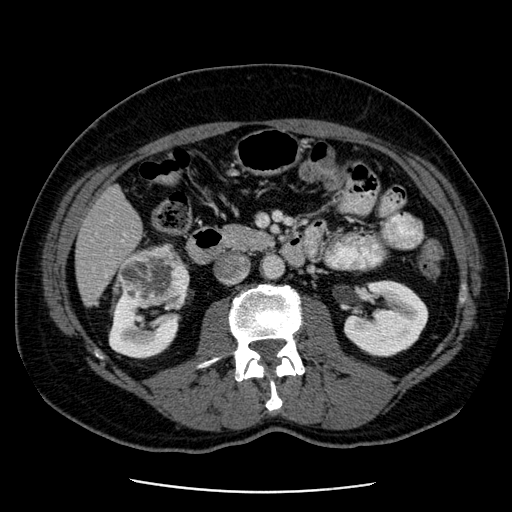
Picture 1: Contrast-enhanced CT, axial slice, soft-tissue window (W 450, L 110).
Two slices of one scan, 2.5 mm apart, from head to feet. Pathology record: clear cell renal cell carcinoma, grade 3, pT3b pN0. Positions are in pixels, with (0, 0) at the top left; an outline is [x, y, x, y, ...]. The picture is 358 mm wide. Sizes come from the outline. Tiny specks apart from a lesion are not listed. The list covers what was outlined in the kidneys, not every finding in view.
Right kidney: outline [188, 285, 186, 303, 177, 311, 180, 319, 176, 336, 165, 350, 157, 355, 136, 358, 120, 354, 110, 348, 108, 335, 119, 295, 134, 307, 148, 308, 139, 311, 144, 313, 147, 322, 154, 316, 150, 311, 156, 310, 161, 314, 165, 312, 161, 305, 180, 295]. Mass in the right kidney: 52 × 42 mm, averaging 120 HU; outline [165, 243, 170, 245, 188, 271, 186, 289, 160, 305, 143, 307, 131, 305, 121, 295, 116, 280, 120, 264, 137, 250]. Left kidney: 61 × 54 mm; outline [383, 280, 407, 286, 423, 300, 427, 310, 426, 323, 417, 340, 408, 349, 388, 356, 373, 355, 361, 350, 344, 332, 345, 320, 353, 307, 359, 307, 361, 312, 369, 317, 375, 310, 385, 307, 383, 298, 376, 297, 368, 288, 369, 283].
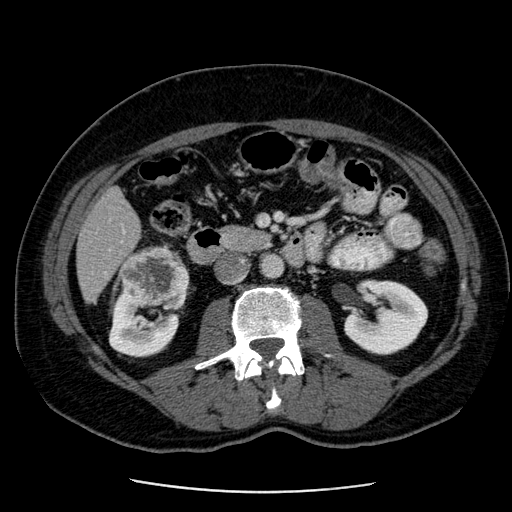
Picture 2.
The right kidney is seen; outline [189, 278, 187, 295, 179, 314, 177, 329, 172, 340, 164, 350, 148, 356, 137, 357, 120, 353, 110, 346, 108, 334, 112, 326, 115, 301, 119, 293, 134, 306, 158, 306, 182, 293]. Mass in the right kidney: 50 × 41 mm, mean 120 HU; outline [154, 246, 165, 246, 177, 252, 188, 273, 188, 283, 182, 293, 158, 305, 131, 304, 122, 297, 118, 273, 131, 254]. The picture shows the left kidney, 60 × 54 mm; outline [366, 281, 392, 281, 407, 286, 424, 301, 427, 309, 425, 324, 415, 339, 396, 352, 372, 353, 361, 348, 345, 333, 344, 323, 351, 307, 357, 306, 367, 319, 373, 321, 376, 312, 387, 306, 384, 299, 363, 285].